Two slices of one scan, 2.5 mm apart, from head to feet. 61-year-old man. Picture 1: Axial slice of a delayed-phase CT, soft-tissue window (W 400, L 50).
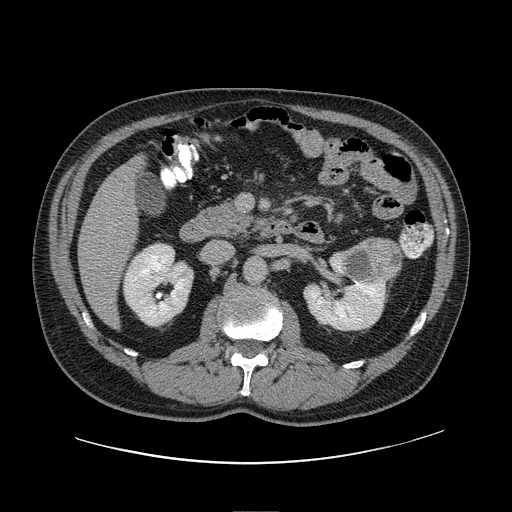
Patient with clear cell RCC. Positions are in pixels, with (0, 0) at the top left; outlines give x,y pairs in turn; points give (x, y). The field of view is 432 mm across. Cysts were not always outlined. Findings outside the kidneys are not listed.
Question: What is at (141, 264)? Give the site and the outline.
Answer: Right kidney, 72 × 58 mm; outline (159,242,171,244,175,252,175,261,185,261,193,271,193,280,183,310,170,321,151,326,141,322,126,303,123,282,133,255,149,244).
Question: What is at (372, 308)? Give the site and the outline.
Answer: Left kidney; outline (355,245,343,260,344,272,359,284,387,281,386,300,379,319,363,330,340,331,318,323,309,312,303,290,308,284,318,284,322,280,330,289,335,289,337,285,320,275,318,268,324,262,327,263,333,252).
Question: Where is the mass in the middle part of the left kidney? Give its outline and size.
Answer: Outline (372,236,395,241,403,256,397,275,386,281,365,284,351,279,344,272,344,260,363,239), 52 mm in long axis.
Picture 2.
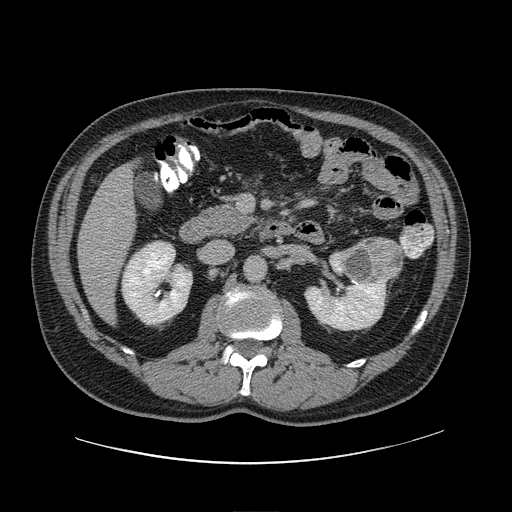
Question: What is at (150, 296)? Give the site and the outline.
Answer: Right kidney, 73 mm in long axis; outline (161,240,173,246,175,251,174,262,186,264,192,273,193,281,187,303,179,313,163,323,149,325,140,321,125,304,121,283,124,268,132,253,145,244).
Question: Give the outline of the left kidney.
Answer: Outline (355,244,343,261,345,274,361,285,388,280,386,299,381,316,370,327,343,331,318,323,309,309,304,293,310,285,319,285,320,278,334,292,335,285,322,275,321,266,324,261,327,262,333,252).
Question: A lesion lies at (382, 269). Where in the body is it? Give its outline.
Answer: Mass in the middle part of the left kidney, 53 × 40 mm; outline (379,236,395,241,403,253,403,264,396,277,377,283,361,284,345,273,344,261,361,239).